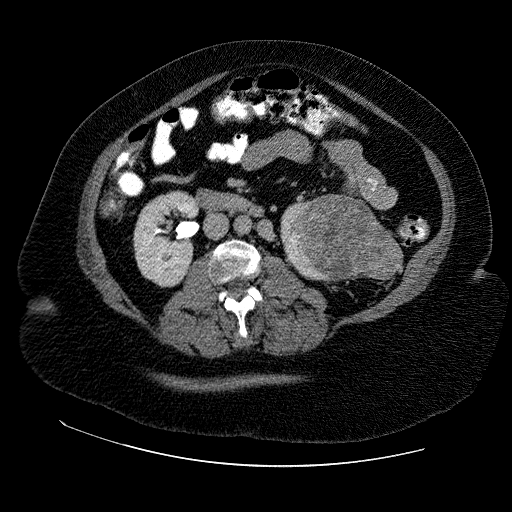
Picture 1: Axial slice of a contrast-enhanced CT (delayed phase), soft-tissue window (W 400, L 90).
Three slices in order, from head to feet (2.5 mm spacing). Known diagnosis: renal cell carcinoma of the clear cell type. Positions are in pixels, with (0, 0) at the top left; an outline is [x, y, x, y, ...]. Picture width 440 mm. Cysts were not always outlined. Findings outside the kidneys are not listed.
Right kidney: 84 × 53 mm, mean 170 HU; outline [180, 191, 194, 198, 198, 209, 193, 218, 194, 225, 190, 238, 193, 247, 192, 257, 185, 274, 178, 284, 161, 286, 141, 274, 134, 256, 134, 229, 141, 210, 157, 196]. The picture shows the left kidney, averaging 145 HU; outline [306, 202, 292, 224, 299, 253, 310, 268, 326, 280, 304, 277, 286, 258, 280, 235, 280, 222, 285, 210, 294, 203]. The picture shows a tumor in the left kidney, 102 × 75 mm, about 70 HU; outline [342, 194, 360, 199, 381, 225, 391, 231, 403, 256, 401, 270, 384, 280, 360, 274, 335, 281, 327, 280, 312, 270, 299, 253, 293, 232, 294, 220, 307, 201, 318, 196].
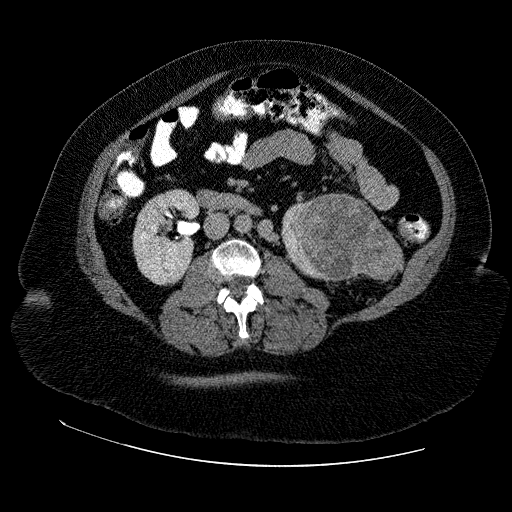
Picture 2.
The picture shows the right kidney, 85 × 54 mm, mean 165 HU; outline [181, 189, 194, 196, 198, 206, 191, 236, 191, 258, 181, 278, 174, 284, 155, 284, 141, 274, 134, 257, 135, 223, 148, 200, 170, 190]. Left kidney: about 140 HU; outline [306, 202, 292, 223, 296, 249, 312, 270, 323, 279, 302, 274, 287, 256, 281, 235, 282, 221, 286, 210, 296, 203]. The picture shows a tumor in the left kidney, 102 mm in long axis, mean 70 HU; outline [343, 193, 361, 199, 401, 247, 402, 268, 387, 280, 361, 274, 336, 281, 326, 280, 301, 257, 293, 234, 294, 219, 303, 204, 317, 196].
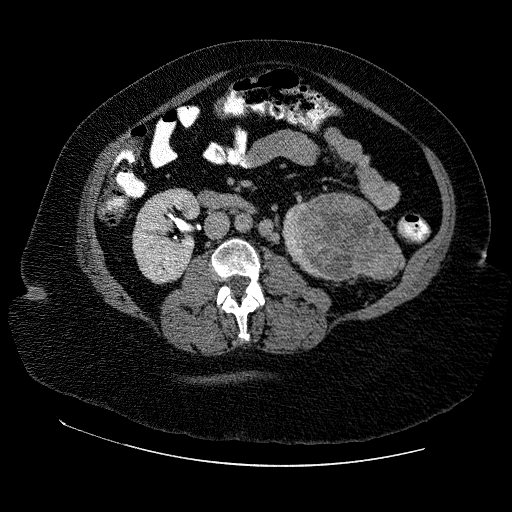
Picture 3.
The right kidney is seen (86 × 55 mm, mean 155 HU); outline [169, 189, 186, 189, 195, 196, 199, 206, 198, 215, 186, 220, 193, 226, 190, 233, 194, 246, 180, 277, 172, 281, 155, 283, 141, 272, 134, 257, 132, 236, 136, 218, 151, 196]. The left kidney is seen (about 145 HU); outline [300, 203, 303, 203, 292, 223, 295, 247, 302, 261, 318, 277, 303, 270, 292, 261, 286, 250, 282, 233, 287, 211]. A tumor in the left kidney is seen (102 × 77 mm, about 70 HU); outline [340, 192, 352, 194, 370, 203, 401, 250, 404, 262, 401, 269, 388, 279, 360, 276, 334, 281, 318, 277, 300, 257, 293, 234, 294, 219, 303, 204, 321, 194].